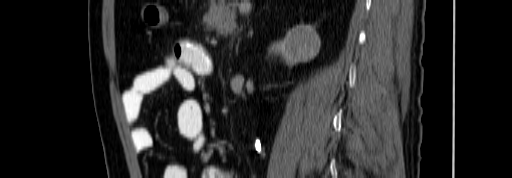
Contrast-enhanced CT, sagittal reformat, soft-tissue window (W 450, L 110).
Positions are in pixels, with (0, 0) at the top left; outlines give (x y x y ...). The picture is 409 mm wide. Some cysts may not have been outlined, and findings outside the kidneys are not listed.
The picture shows the left kidney, about 75 HU; outline (284 38 285 55 295 64 288 65 281 57 269 52 269 47 275 41). Left renal mass: 34 × 31 mm, about 75 HU; outline (301 23 305 25 313 25 320 42 318 52 314 58 307 61 294 61 288 58 285 51 285 35 286 31 295 25).